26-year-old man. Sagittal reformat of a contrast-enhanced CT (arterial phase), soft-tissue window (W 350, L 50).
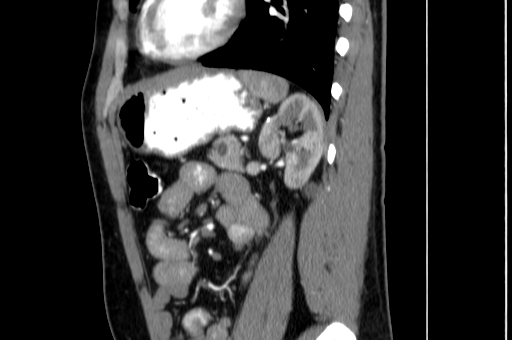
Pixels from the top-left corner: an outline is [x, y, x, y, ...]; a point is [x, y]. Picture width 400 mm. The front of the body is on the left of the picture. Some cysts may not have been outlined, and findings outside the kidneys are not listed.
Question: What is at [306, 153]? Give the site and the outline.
Answer: Left kidney, 76 × 52 mm; outline [298, 92, 308, 96, 320, 107, 323, 116, 323, 151, 308, 182, 300, 188, 291, 188, 284, 183, 284, 169, 276, 165, 276, 160, 270, 160, 262, 154, 258, 139, 265, 120, 275, 114, 286, 98].
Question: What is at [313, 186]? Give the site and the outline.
Answer: Outer part of the left renal cyst, 14 × 12 mm; outline [308, 182, 318, 185, 318, 191, 313, 197, 307, 197, 301, 188, 303, 184].